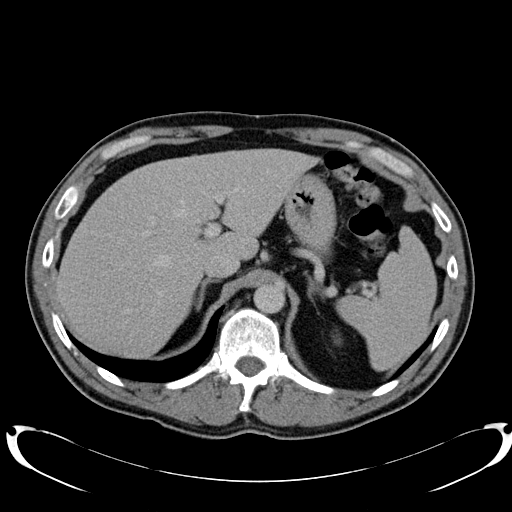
Picture 1: Axial slice of a venous-phase CT, soft-tissue window.
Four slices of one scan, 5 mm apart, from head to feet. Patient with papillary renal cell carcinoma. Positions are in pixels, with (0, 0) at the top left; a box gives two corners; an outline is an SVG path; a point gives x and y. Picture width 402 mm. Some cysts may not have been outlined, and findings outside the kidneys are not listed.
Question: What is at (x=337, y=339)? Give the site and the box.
Answer: Left kidney, 0.8 × 0.6 cm; box x1=333 y1=335 x2=340 y2=344.
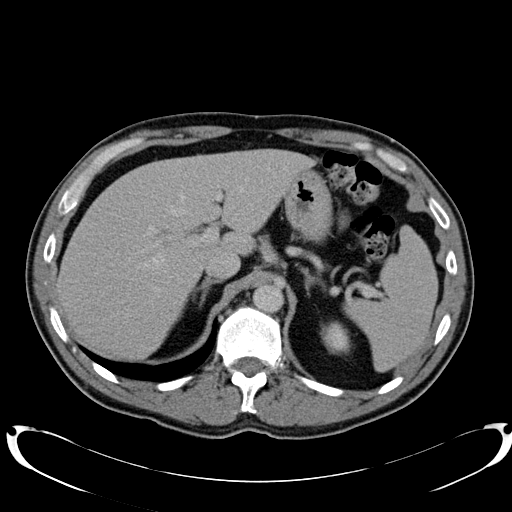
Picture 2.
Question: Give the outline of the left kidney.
Answer: Outline M332 321H337L348 330L351 344L349 352L346 353H334L327 350L320 334L322 324Z, 3.0 cm in long axis.
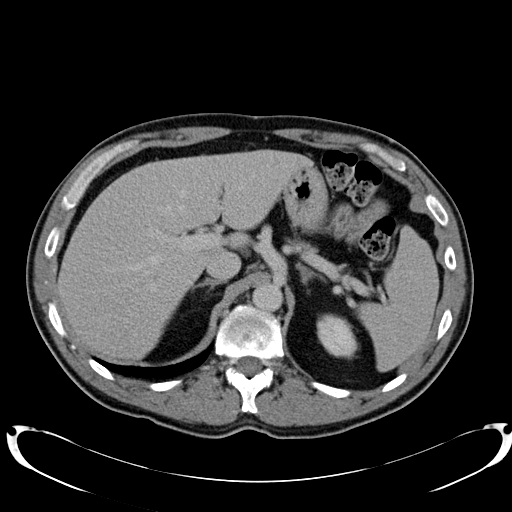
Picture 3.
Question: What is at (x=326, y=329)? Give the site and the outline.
Answer: Left kidney, 4.1 × 2.8 cm; outline M330 313L344 318L351 324V331L357 344V349L351 357L335 356L322 345L318 338L316 326L317 320L321 315Z.
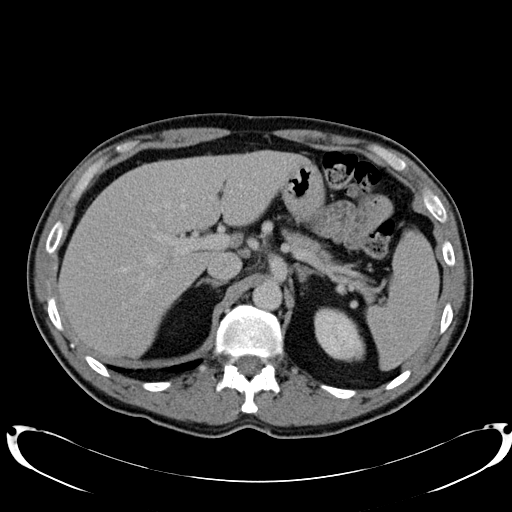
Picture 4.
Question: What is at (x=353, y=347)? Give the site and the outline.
Answer: Left kidney, 5.3 × 3.3 cm; outline M320 308L340 310L351 318L365 345L363 359L345 361L335 359L324 351L318 343L314 331V315L316 310Z.